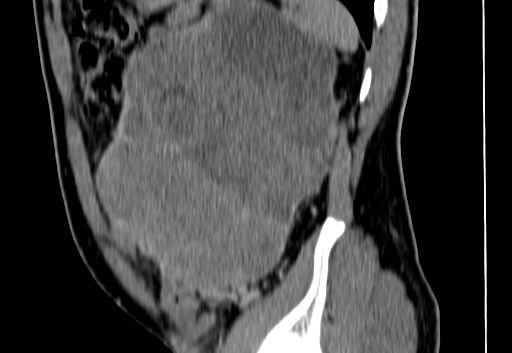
Sagittal reformat of a delayed-phase CT, soft-tissue window (W 300, L 70).
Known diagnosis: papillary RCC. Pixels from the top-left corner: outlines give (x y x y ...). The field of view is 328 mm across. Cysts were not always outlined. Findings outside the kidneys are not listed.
The picture shows a part of the left renal mass at the edge of the picture, outline (261 0 275 7 287 20 334 50 337 61 333 92 337 110 334 149 319 191 313 196 304 199 294 212 292 225 276 266 266 276 259 280 241 283 228 292 225 299 215 301 179 277 178 270 163 259 147 254 144 244 136 244 130 253 119 248 112 239 110 218 99 200 95 175 99 160 113 138 122 112 123 72 131 54 146 42 151 28 158 25 193 24 215 1).